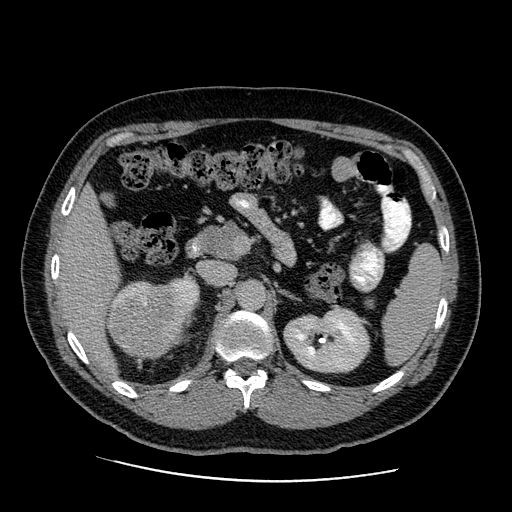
Axial slice of a contrast-enhanced CT (delayed phase), soft-tissue window (W 360, L 60).
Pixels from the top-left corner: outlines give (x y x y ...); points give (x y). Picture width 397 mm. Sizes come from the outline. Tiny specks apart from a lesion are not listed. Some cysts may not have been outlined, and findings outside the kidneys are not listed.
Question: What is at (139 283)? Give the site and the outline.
Answer: Right kidney (part 1 of 2); outline (133 281 147 281 154 284 127 299 109 314 113 299 128 283).
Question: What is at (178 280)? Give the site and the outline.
Answer: Right kidney (part 2 of 2); outline (185 275 191 276 196 282 199 290 197 302 196 303 192 293 184 285 166 283 173 279 182 278).
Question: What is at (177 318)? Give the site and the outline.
Answer: Region outlined for the mass in the right kidney; outline (173 284 187 287 195 303 183 341 153 359 131 356 114 342 107 324 109 315 118 306 153 285).
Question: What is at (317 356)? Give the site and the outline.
Answer: Left kidney, 69 mm in long axis; outline (339 307 353 311 360 316 369 337 369 351 358 367 345 372 323 372 304 367 295 359 283 339 283 330 286 323 303 315 311 314 322 317 328 311).
The mass in the right kidney proved to be clear cell renal cell carcinoma.